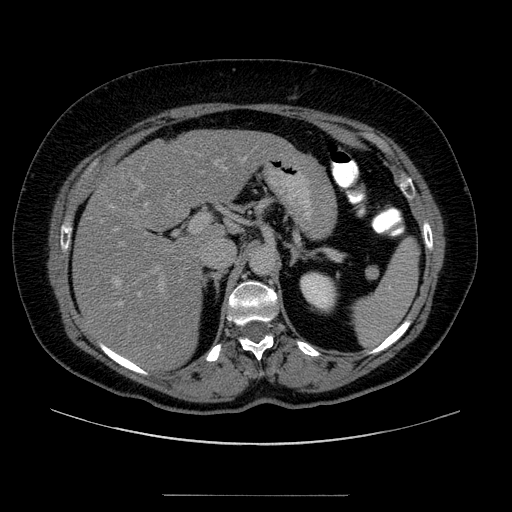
Picture 1: Delayed-phase CT, axial slice, soft-tissue window (W 400, L 90).
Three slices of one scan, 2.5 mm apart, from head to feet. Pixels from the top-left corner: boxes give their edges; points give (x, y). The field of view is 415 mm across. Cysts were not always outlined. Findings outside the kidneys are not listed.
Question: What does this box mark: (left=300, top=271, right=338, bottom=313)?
Answer: Left kidney, 38 × 29 mm, averaging 145 HU.
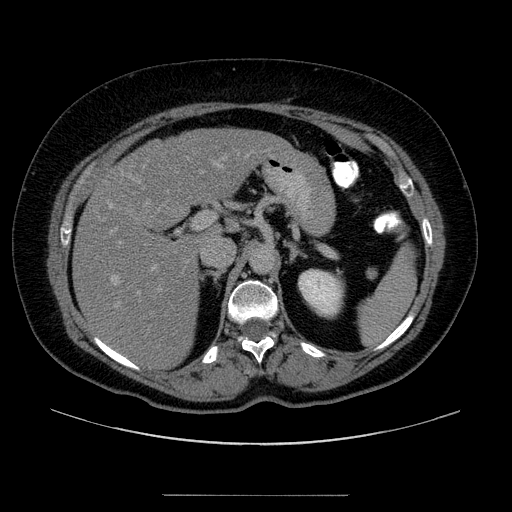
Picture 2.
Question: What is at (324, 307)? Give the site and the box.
Answer: Left kidney, 47 × 38 mm; box (left=297, top=267, right=345, bottom=319).
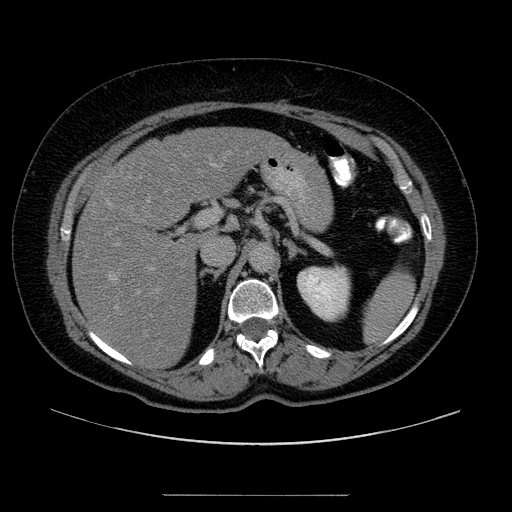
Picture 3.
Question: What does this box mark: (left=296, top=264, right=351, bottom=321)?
Answer: Left kidney, 52 × 45 mm, mean 165 HU.
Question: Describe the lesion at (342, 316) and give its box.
Answer: Edge of the left renal cyst, 8 × 3 mm; box (left=336, top=315, right=344, bottom=321).